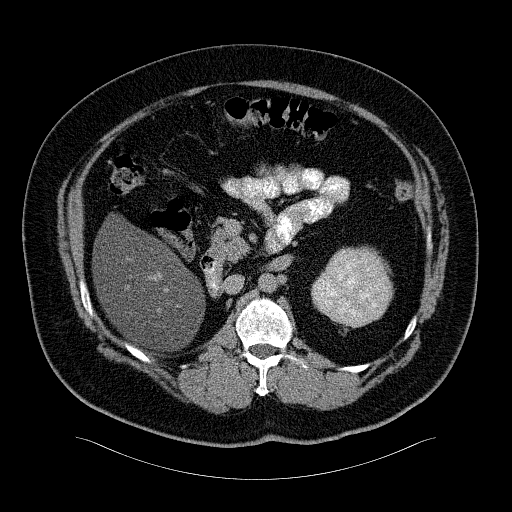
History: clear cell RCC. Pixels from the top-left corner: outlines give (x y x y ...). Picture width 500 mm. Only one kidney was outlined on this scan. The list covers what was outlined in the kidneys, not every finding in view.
FINDINGS: The picture shows the left kidney, 84 × 79 mm; outline (367 246 378 251 388 265 392 298 379 319 362 326 346 326 333 321 313 306 311 287 337 250 343 247).
Axial slice of a contrast-enhanced CT, soft-tissue window.